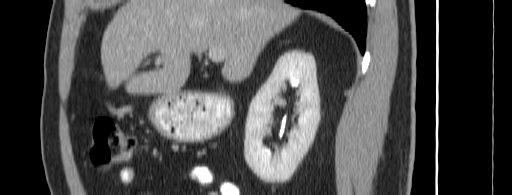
Contrast-enhanced CT, sagittal reformat, soft-tissue window (W 400, L 40).
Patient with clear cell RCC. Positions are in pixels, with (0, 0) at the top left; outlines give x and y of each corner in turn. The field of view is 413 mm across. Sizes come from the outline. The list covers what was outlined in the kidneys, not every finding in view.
Right kidney: 11.2 × 5.8 cm; <outline>287 50 304 50 311 53 315 59 321 117 310 147 290 178 283 182 265 182 253 172 245 160 244 140 247 111 251 99 270 74 277 58</outline>.